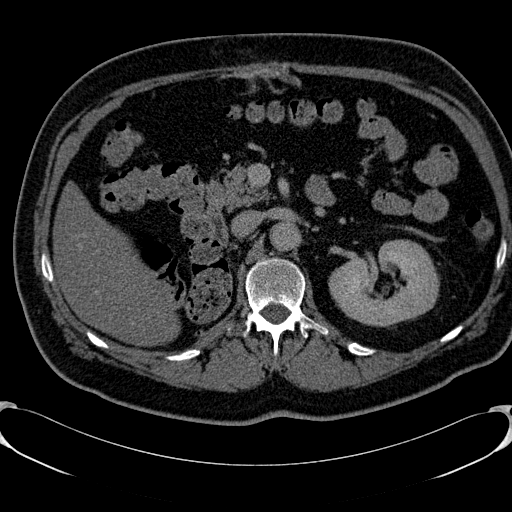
Picture 1: Axial slice of a contrast-enhanced CT (venous phase), soft-tissue window (W 450, L 110).
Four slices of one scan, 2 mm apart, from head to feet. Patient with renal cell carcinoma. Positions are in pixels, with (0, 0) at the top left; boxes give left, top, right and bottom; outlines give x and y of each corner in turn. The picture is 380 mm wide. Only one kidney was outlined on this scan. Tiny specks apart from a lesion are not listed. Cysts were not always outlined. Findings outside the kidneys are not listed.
The picture shows the left kidney, 83 mm in long axis; <outline>408 239 419 245 432 261 439 278 438 296 433 308 412 319 388 326 365 324 348 316 335 303 329 291 328 278 334 269 347 262 351 256 364 257 370 254 377 264 379 249 389 240</outline>.
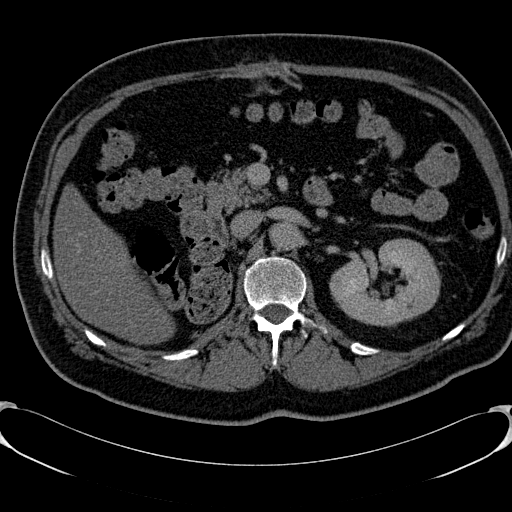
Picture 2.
Left kidney (part 1 of 2): 84 mm in long axis; <outline>409 238 421 244 433 257 441 279 436 303 423 313 394 325 369 324 349 316 334 302 330 293 329 281 334 271 349 262 355 254 361 256 370 252 377 258 380 247 387 240</outline>. The picture shows the left kidney (part 2 of 2), 10 × 4 mm; <box>383 283 388 295</box>.
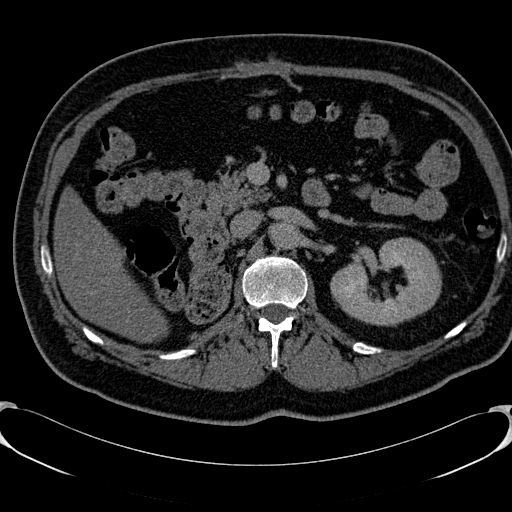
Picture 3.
The picture shows the left kidney, 85 × 64 mm; <outline>411 237 432 253 442 275 441 292 433 306 412 318 395 325 368 323 347 314 332 297 329 285 332 275 352 262 354 255 372 252 377 257 380 248 389 239</outline>.
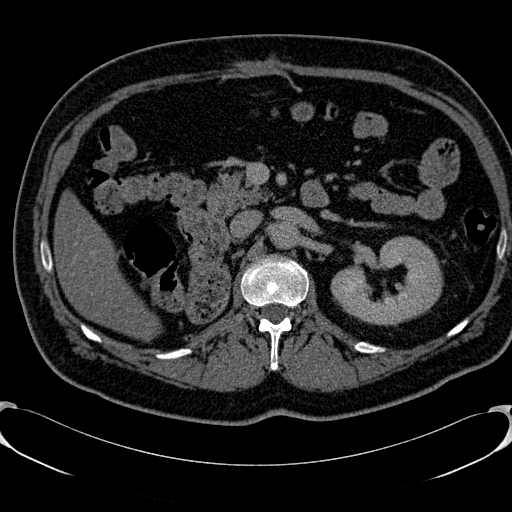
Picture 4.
The left kidney is seen (85 × 63 mm); <outline>411 236 433 252 442 272 443 285 435 304 419 315 394 325 369 323 349 314 333 298 330 284 333 275 353 264 357 255 371 252 378 256 380 248 389 239</outline>.